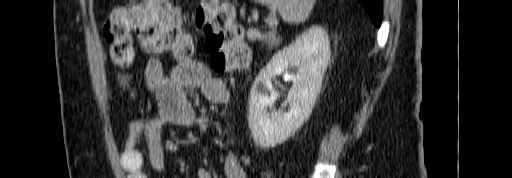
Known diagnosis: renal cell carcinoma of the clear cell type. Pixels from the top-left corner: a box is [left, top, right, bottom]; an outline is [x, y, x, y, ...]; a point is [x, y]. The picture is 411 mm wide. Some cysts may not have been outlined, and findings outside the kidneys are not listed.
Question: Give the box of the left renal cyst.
Answer: Box [256, 81, 267, 93], 1.1 cm in long axis, averaging 20 HU.
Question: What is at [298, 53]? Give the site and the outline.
Answer: Left kidney, 11.1 × 5.3 cm, mean 105 HU; outline [311, 25, 321, 25, 329, 37, 331, 60, 317, 102, 304, 123, 289, 139, 268, 149, 261, 149, 250, 136, 247, 118, 249, 92, 253, 81, 277, 50, 287, 46, 296, 35].
Sagittal reformat of a contrast-enhanced CT (delayed phase), soft-tissue window (W 350, L 50).